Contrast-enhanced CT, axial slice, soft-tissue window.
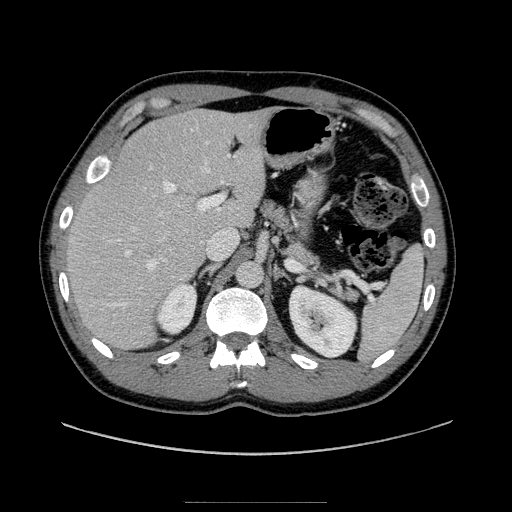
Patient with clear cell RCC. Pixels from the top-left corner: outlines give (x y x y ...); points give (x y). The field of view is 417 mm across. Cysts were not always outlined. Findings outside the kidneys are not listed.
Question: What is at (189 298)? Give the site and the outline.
Answer: Right kidney, 4.5 cm in long axis; outline (181 284 191 284 194 286 196 292 196 303 192 321 185 329 178 333 169 334 163 331 159 327 157 320 158 310 160 305 173 287).
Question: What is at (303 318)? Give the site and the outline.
Answer: Left kidney, 6.8 × 4.8 cm; outline (296 286 307 286 337 299 354 312 356 319 354 339 343 354 333 357 324 356 297 336 288 309 290 294).